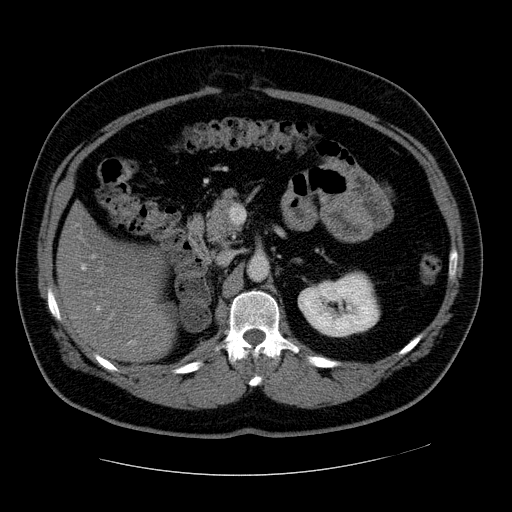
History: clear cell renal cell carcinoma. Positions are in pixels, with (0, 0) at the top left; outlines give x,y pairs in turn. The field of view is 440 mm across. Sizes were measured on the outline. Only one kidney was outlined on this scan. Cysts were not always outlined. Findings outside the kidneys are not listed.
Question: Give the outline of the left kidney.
Answer: Outline (348,271,366,272,373,283,380,307,380,318,373,326,364,332,333,337,318,332,306,321,299,309,299,292,324,279,335,279), 7.4 cm in long axis.
Contrast-enhanced CT, axial slice, soft-tissue window.